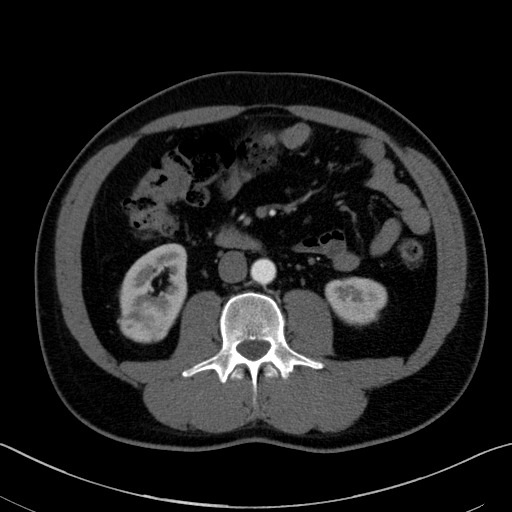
Axial slice of a contrast-enhanced CT, soft-tissue window (W 450, L 110).
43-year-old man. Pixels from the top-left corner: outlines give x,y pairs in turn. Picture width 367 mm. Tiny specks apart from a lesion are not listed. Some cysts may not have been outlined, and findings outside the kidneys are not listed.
The picture shows a mass in the right kidney, 38 × 31 mm, mean 120 HU; outline (143,301,155,304,166,318,167,331,165,337,155,342,143,343,124,336,117,322,121,311,132,304). The picture shows the right kidney, averaging 120 HU; outline (174,243,182,245,186,252,187,290,183,305,171,328,168,331,167,318,163,311,149,300,132,304,120,313,118,294,124,275,130,266,146,252,163,244). The left kidney is seen (46 mm in long axis, about 125 HU); outline (350,276,373,279,385,288,385,306,375,321,362,325,348,324,335,315,326,300,324,288,327,282).
Pathology of the mass in the right kidney: clear cell renal cell carcinoma.